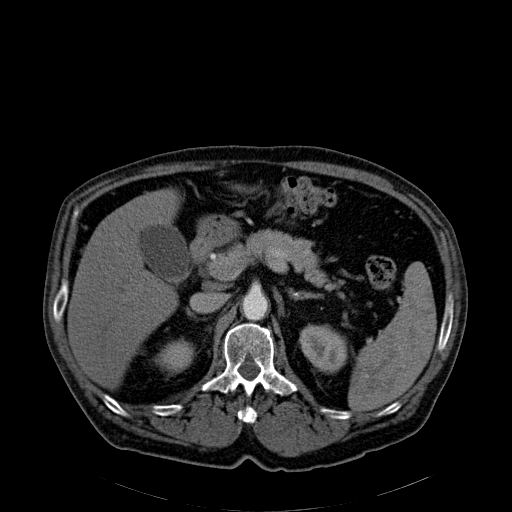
Picture 1: Contrast-enhanced CT (arterial phase), axial slice, soft-tissue window (W 400, L 90).
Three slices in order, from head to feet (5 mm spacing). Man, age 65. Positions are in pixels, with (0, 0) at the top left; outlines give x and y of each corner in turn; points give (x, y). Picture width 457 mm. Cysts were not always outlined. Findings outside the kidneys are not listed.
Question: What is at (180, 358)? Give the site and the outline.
Answer: Right kidney, 3.8 × 2.9 cm, mean 55 HU; <outline>179 339 191 342 195 354 192 362 186 369 171 374 156 365 154 358 167 343</outline>.
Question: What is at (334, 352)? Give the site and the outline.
Answer: Left kidney, 5.0 × 3.7 cm, mean 80 HU; <outline>309 324 327 325 344 336 347 348 344 365 330 373 314 367 303 355 299 343 300 332</outline>.
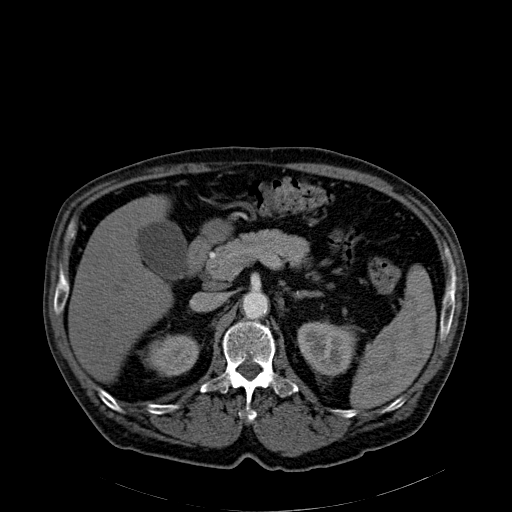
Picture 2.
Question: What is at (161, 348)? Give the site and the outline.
Answer: Right kidney, 5.2 × 3.9 cm, averaging 70 HU; <outline>168 334 190 335 197 340 199 350 197 359 189 370 176 376 161 376 145 365 143 358 150 341</outline>.
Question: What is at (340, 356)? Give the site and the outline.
Answer: Left kidney, 5.7 cm in long axis, about 75 HU; <outline>325 321 355 330 357 339 354 355 344 372 329 376 313 370 298 346 298 330 302 324</outline>.
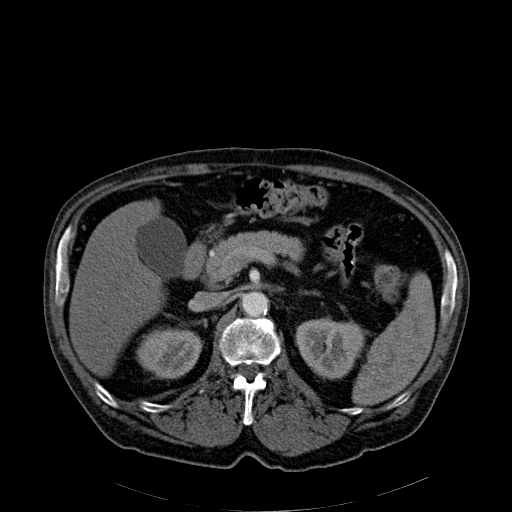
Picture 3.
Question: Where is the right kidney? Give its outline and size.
Answer: <outline>153 329 187 329 199 336 202 348 191 370 176 378 160 378 140 365 135 351 143 335</outline>, 6.1 cm in long axis, averaging 70 HU.
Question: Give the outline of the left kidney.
Answer: <outline>326 318 336 322 354 323 364 330 364 344 347 374 331 379 320 376 307 365 296 342 296 333 300 324 313 319</outline>, 6.2 × 5.2 cm, mean 75 HU.